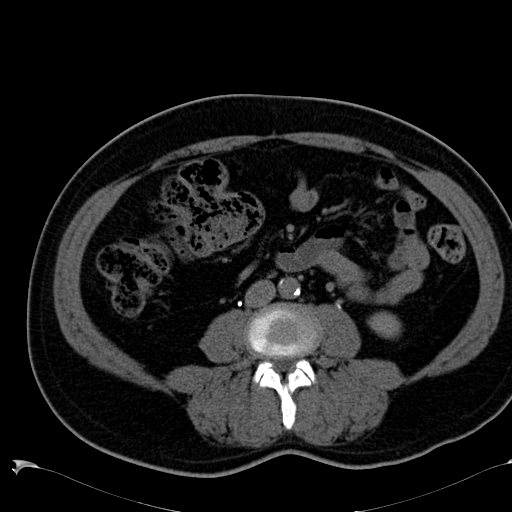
Picture 1: Contrast-enhanced CT (delayed phase), axial slice, soft-tissue window (W 450, L 110).
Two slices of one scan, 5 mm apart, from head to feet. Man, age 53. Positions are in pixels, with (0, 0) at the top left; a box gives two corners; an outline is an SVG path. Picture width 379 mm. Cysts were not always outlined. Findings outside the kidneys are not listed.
- Left kidney: 27 × 19 mm, averaging 65 HU; outline M387 311L397 316L401 324V331L397 337H383L370 327L367 322L368 317L376 312Z
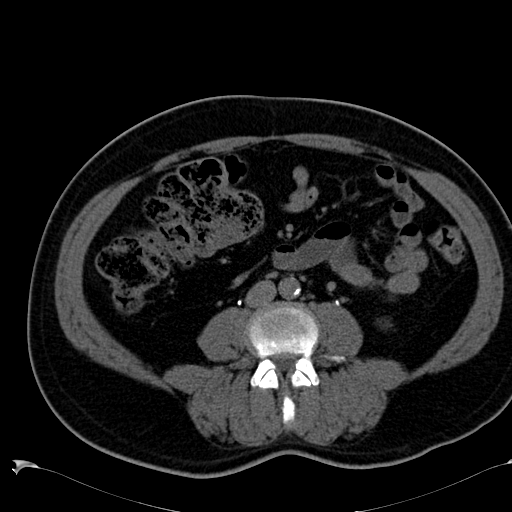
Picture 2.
- Left kidney: 5 mm in long axis; box x1=383 y1=321 x2=389 y2=326